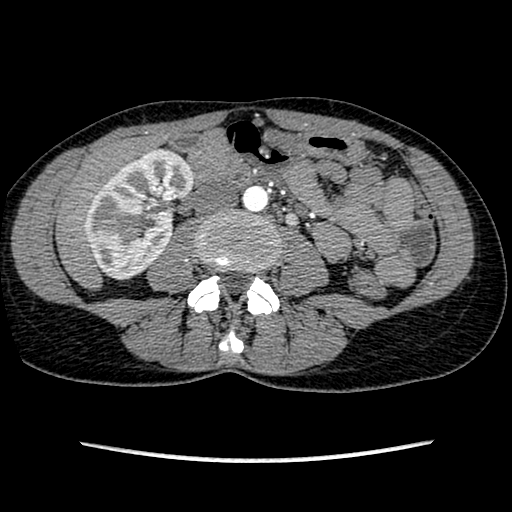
Picture 1: Contrast-enhanced CT (arterial phase), axial slice, soft-tissue window (W 350, L 50).
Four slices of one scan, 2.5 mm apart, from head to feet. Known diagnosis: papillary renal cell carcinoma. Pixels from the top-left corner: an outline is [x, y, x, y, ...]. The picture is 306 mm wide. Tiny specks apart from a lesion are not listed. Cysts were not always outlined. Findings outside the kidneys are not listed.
| Finding | Details | Position |
|---|---|---|
| Edge of the tumor in the lower pole of the right kidney | 28 mm in long axis | outline [100, 208, 116, 208, 120, 211, 131, 214, 132, 215, 136, 217, 137, 219, 138, 227, 136, 234, 127, 240, 123, 240, 117, 234, 109, 235, 104, 234, 103, 232, 95, 232, 93, 230, 93, 222, 95, 213] |
| Right kidney | – | outline [150, 150, 171, 150, 185, 159, 191, 169, 193, 181, 191, 192, 181, 201, 176, 201, 180, 206, 173, 214, 170, 240, 161, 255, 139, 274, 128, 279, 114, 279, 100, 269, 86, 237, 85, 220, 91, 201, 103, 183, 125, 164] |
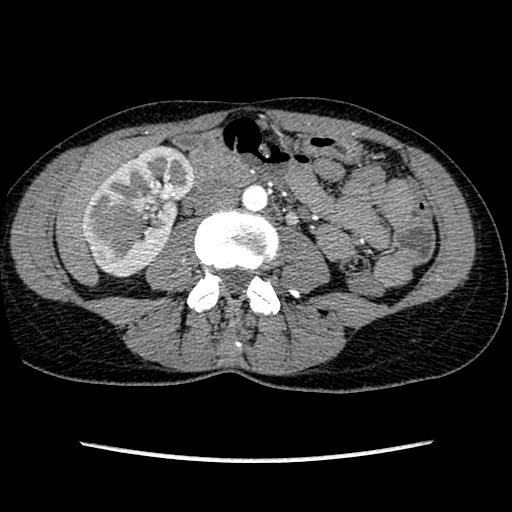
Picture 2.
| Finding | Details | Position |
|---|---|---|
| Tumor in the lower pole of the right kidney | 33 × 28 mm | outline [127, 201, 132, 203, 141, 221, 141, 230, 138, 236, 128, 244, 121, 246, 113, 246, 108, 241, 98, 239, 90, 232, 88, 225, 90, 212, 98, 204] |
| Right kidney | – | outline [156, 147, 170, 147, 185, 155, 190, 163, 193, 182, 191, 190, 177, 202, 178, 212, 166, 244, 154, 260, 136, 274, 125, 277, 108, 274, 100, 269, 84, 235, 84, 215, 91, 196, 115, 169, 145, 150] |
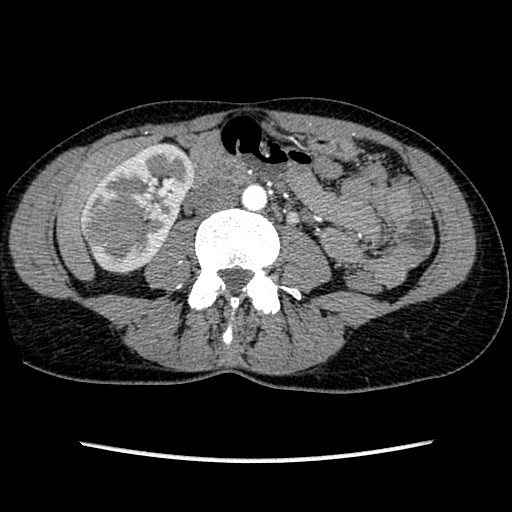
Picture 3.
| Finding | Details | Position |
|---|---|---|
| Tumor in the lower pole of the right kidney | 39 × 35 mm | outline [115, 196, 136, 199, 142, 209, 143, 231, 132, 246, 125, 249, 108, 250, 86, 241, 83, 221, 84, 213, 90, 204, 98, 199] |
| Right kidney | – | outline [155, 144, 175, 144, 190, 159, 193, 180, 166, 239, 156, 254, 137, 269, 123, 274, 103, 269, 91, 254, 88, 243, 108, 251, 125, 250, 132, 246, 144, 232, 143, 208, 136, 199, 129, 195, 98, 198, 86, 209, 81, 225, 81, 216, 91, 192, 105, 174, 140, 150] |
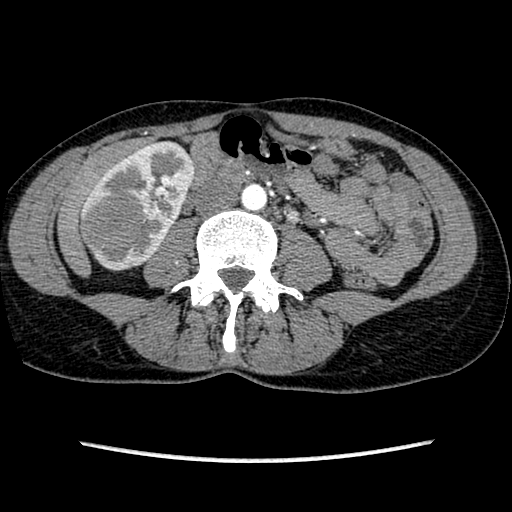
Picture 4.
| Finding | Details | Position |
|---|---|---|
| Tumor in the lower pole of the right kidney | 42 mm in long axis | outline [128, 192, 137, 196, 142, 204, 144, 223, 142, 236, 132, 247, 122, 251, 109, 252, 91, 249, 85, 245, 80, 223, 81, 214, 89, 202, 110, 193] |
| Right kidney | – | outline [167, 140, 181, 145, 193, 164, 192, 181, 181, 211, 157, 251, 142, 264, 128, 269, 111, 270, 100, 265, 89, 248, 109, 253, 129, 249, 144, 234, 145, 215, 139, 198, 127, 191, 110, 192, 94, 198, 83, 210, 86, 198, 95, 184, 115, 163, 145, 145] |